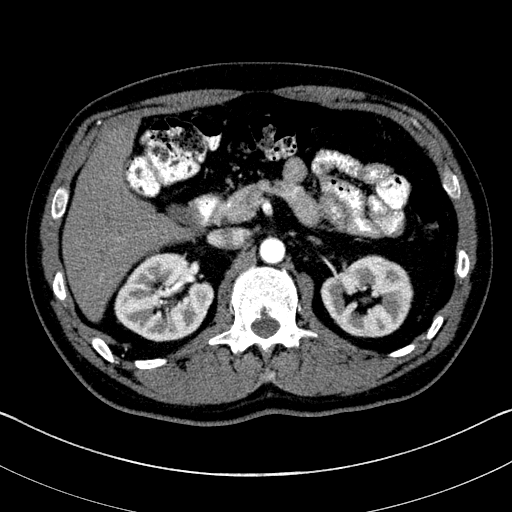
Picture 1: Axial slice of an arterial-phase CT, soft-tissue window (W 300, L 70).
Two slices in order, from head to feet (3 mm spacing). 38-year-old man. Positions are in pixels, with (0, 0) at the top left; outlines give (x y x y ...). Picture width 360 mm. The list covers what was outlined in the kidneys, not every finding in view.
Right kidney: 71 mm in long axis; outline (162 253 174 253 186 257 197 281 208 283 213 297 203 320 194 332 172 340 148 339 128 329 117 319 114 309 116 295 132 270 145 258). The picture shows the left kidney, 65 × 58 mm; outline (367 256 380 256 398 264 409 277 412 289 409 309 396 330 387 334 351 334 342 330 328 313 322 299 322 286 327 278 346 269 353 262).
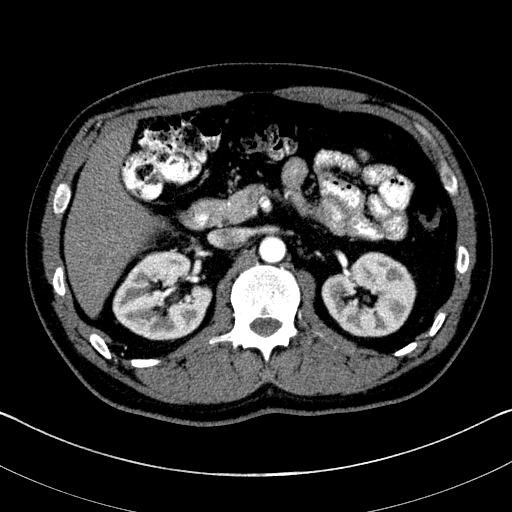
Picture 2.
Right kidney: 71 mm in long axis; outline (174 250 190 260 195 279 198 285 209 288 210 301 201 322 191 333 173 339 150 339 132 332 117 321 112 309 113 298 128 272 145 255). The picture shows the left kidney, 66 mm in long axis; outline (368 253 380 253 402 264 409 272 415 287 412 307 404 322 396 331 380 336 356 335 343 330 328 311 322 296 322 287 327 278 350 268 359 257).